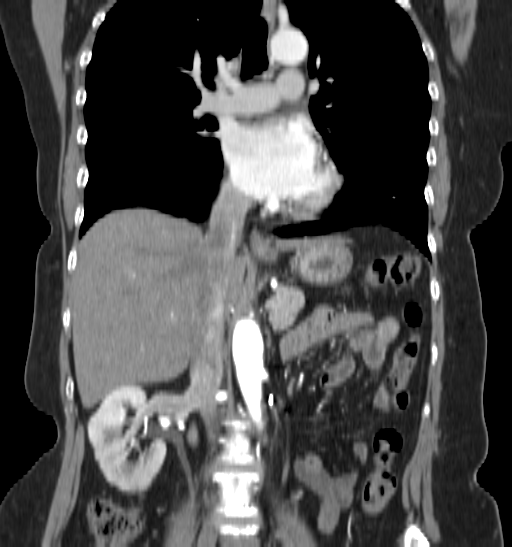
Arterial-phase CT, coronal reformat, soft-tissue window.
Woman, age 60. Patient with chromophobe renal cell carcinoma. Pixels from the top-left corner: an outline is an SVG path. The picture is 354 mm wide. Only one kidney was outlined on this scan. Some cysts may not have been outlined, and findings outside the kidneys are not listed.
- Right kidney: 76 × 58 mm; outline M120 386H140L148 399L158 391L164 392L168 397L167 415L173 431V440L166 439V454L161 467L150 485L137 494H129L106 480L94 458L87 433V422L105 396Z